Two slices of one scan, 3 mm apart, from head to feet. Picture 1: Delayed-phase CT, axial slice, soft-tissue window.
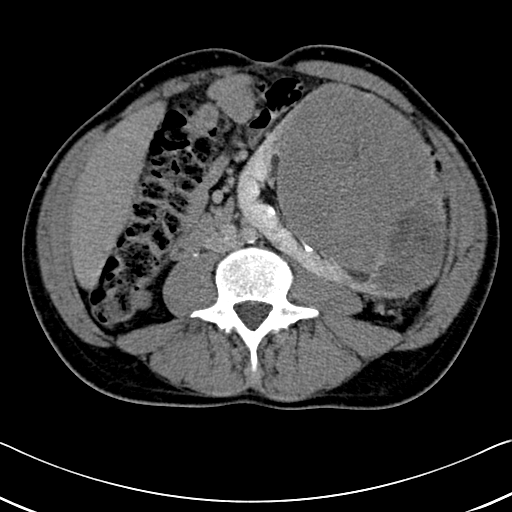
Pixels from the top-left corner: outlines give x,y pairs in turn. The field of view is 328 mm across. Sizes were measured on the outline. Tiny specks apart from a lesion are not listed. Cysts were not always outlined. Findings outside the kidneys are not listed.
Left kidney: outline (270,133,274,136,272,147,275,151,269,162,274,186,266,186,260,192,261,196,267,203,276,208,282,223,302,244,313,250,329,266,337,269,343,275,342,278,332,279,309,271,292,257,274,246,243,217,238,197,240,173,248,159). Left renal mass: 149 × 106 mm; outline (324,83,349,85,383,98,416,125,431,147,436,175,444,190,446,248,437,279,407,299,384,299,351,287,343,279,343,272,329,266,313,250,298,241,282,223,270,162,275,151,272,132,297,102).
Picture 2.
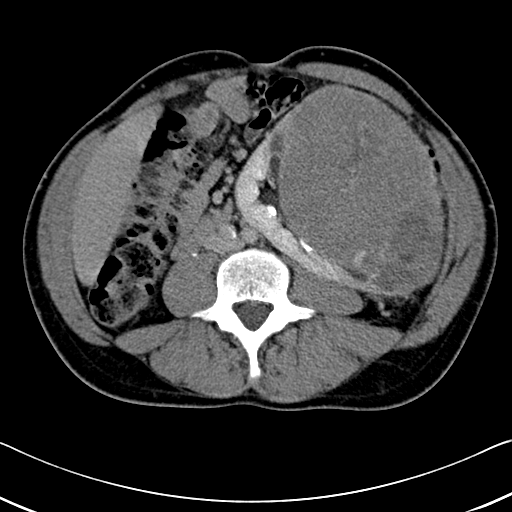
The picture shows the left kidney, outline (267,135,271,154,268,165,275,186,272,187,264,183,259,198,278,208,283,226,297,240,341,274,337,279,309,271,280,252,242,218,236,204,236,180,250,154). Left renal mass: 146 × 104 mm; outline (325,84,344,85,379,98,403,116,427,146,427,153,436,172,444,214,443,253,434,280,404,297,365,292,339,279,341,272,329,266,297,240,282,220,277,204,276,181,269,165,272,154,269,150,268,133,304,96).
The left renal mass proved to be papillary RCC.